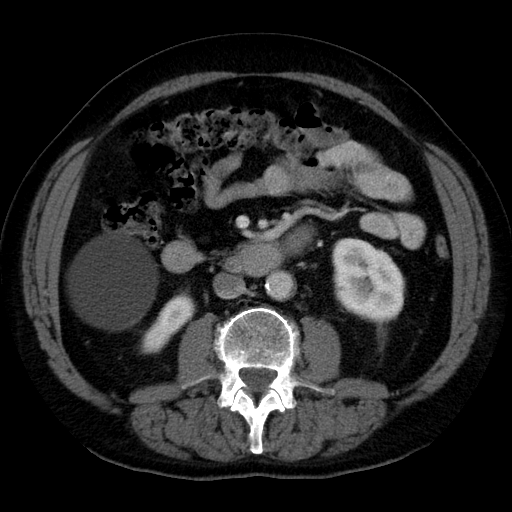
Picture 1: Axial slice of a contrast-enhanced CT (venous phase), soft-tissue window (W 450, L 110).
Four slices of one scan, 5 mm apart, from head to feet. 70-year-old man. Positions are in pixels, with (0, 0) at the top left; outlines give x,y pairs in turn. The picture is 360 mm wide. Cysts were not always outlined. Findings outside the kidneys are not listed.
- Cyst in the right kidney: 7.1 × 6.5 cm, mean 5 HU; outline (113,231,124,232,138,239,156,263,158,275,155,297,145,315,131,327,118,331,103,329,78,316,71,305,66,277,82,246)
- Right kidney: outline (179,293,191,295,195,306,192,318,159,353,139,353,141,337,163,304)
- Left kidney: 6.9 × 5.0 cm, mean 180 HU; outline (345,238,364,240,380,248,395,262,404,279,403,305,396,318,372,322,350,313,336,301,332,253,338,240)
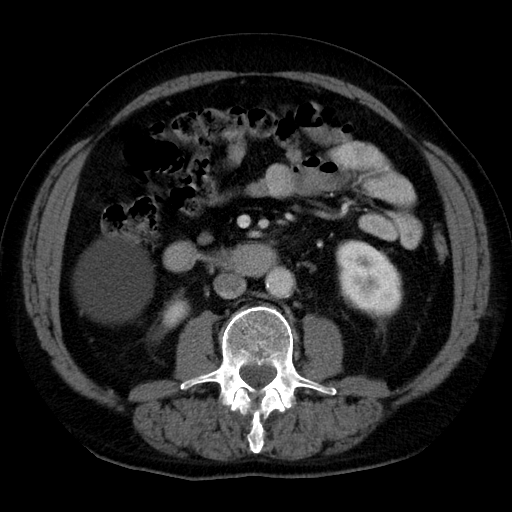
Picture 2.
- Cyst in the right kidney: 6.3 × 5.6 cm, averaging 0 HU; outline (123,236,140,244,153,266,151,295,140,313,120,323,97,321,81,310,74,287,76,268,81,255,102,238)
- Right kidney: outline (176,299,187,300,190,308,187,318,167,331,159,339,151,339,150,336,159,324,161,314,165,305)
- Left kidney: 6.3 cm in long axis, mean 180 HU; outline (348,240,368,243,383,252,400,274,401,303,395,314,384,317,371,316,344,301,340,292,336,260,339,243)
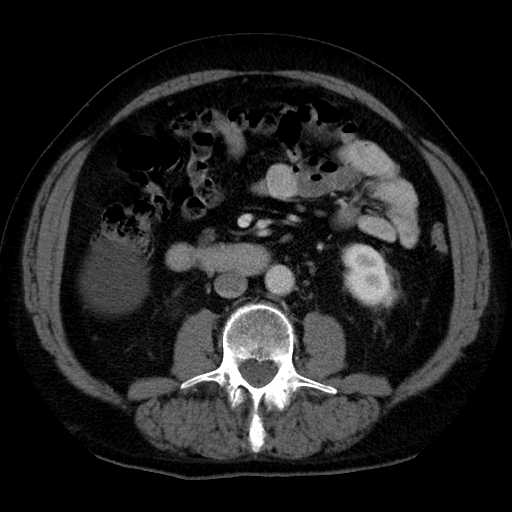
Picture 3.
- Cyst in the right kidney: 5.2 × 4.9 cm, averaging 5 HU; outline (101,242,129,244,145,261,147,291,138,305,122,313,96,310,84,301,80,281,85,261)
- Left kidney: 5.4 × 3.5 cm; outline (353,243,369,245,379,252,394,278,398,296,394,305,388,307,372,307,362,304,353,298,343,283,344,267,341,254,343,247)
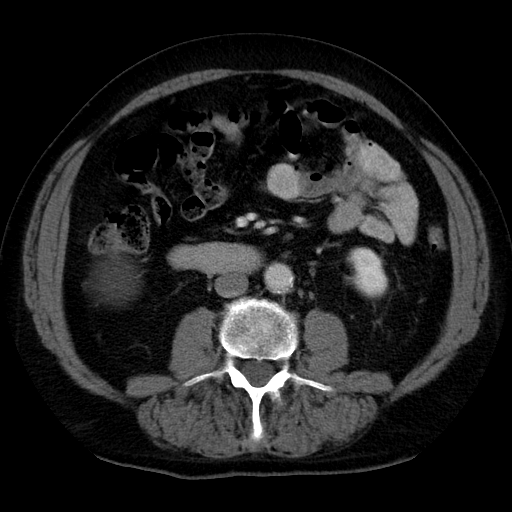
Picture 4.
- Edge of the cyst in the right kidney: 4.1 cm in long axis; outline (110,252,125,253,132,259,140,274,139,292,133,299,121,305,98,301,96,292,84,285,90,277,95,262)
- Left kidney: 4.1 cm in long axis; outline (354,247,368,247,382,260,388,286,387,292,378,299,364,297,351,282,353,270,347,257)